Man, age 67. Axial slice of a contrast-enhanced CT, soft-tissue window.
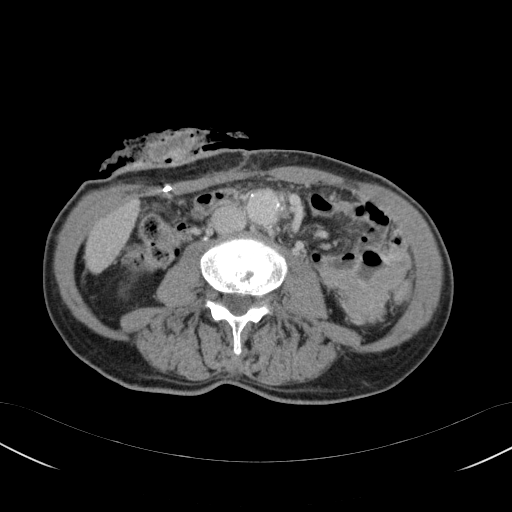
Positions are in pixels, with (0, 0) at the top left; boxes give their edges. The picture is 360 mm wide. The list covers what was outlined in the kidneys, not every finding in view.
FINDINGS: A small part of the right kidney is seen; box (left=122, top=291, right=122, bottom=291).